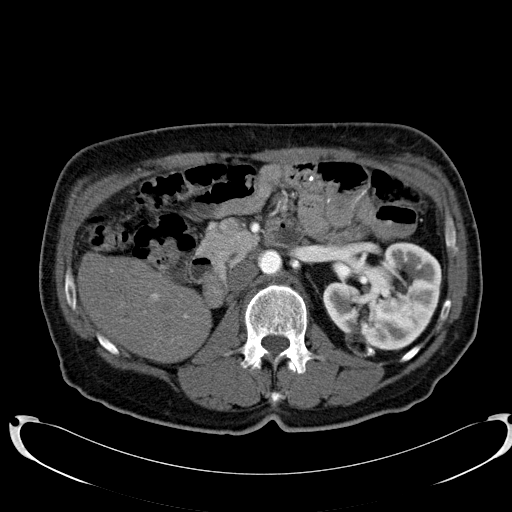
Picture 1: Contrast-enhanced CT (arterial phase), axial slice, soft-tissue window (W 400, L 90).
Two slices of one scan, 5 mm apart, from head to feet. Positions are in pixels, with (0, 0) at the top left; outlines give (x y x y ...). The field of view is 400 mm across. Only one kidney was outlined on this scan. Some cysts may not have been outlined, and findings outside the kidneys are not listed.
The picture shows the region outlined as a mass in the upper pole of the left kidney, outline (351 331 358 331 364 335 368 345 368 354 358 355 349 348 345 339 346 333). The picture shows the left kidney, 97 × 72 mm; outline (411 243 430 252 441 269 439 298 429 322 420 334 404 347 383 349 369 345 359 330 346 333 326 312 323 300 325 287 359 270 367 263 377 263 392 244).
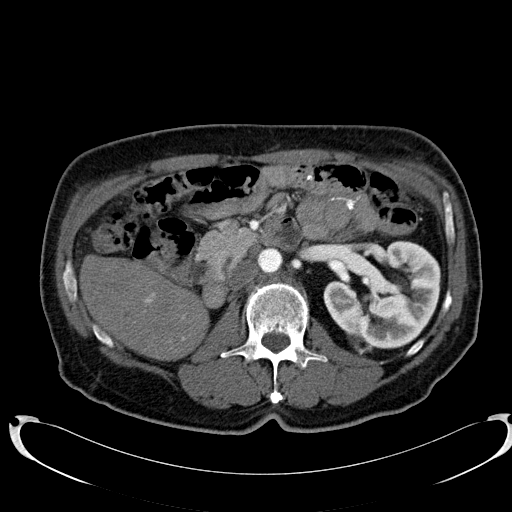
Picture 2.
Region outlined as a mass in the upper pole of the left kidney: outline (360 334 369 342 369 345 358 351 349 344 348 335). Left kidney: 95 × 74 mm; outline (393 242 415 243 435 257 440 269 438 300 430 319 420 333 411 342 398 347 373 347 360 333 348 334 333 320 325 306 325 285 333 280 349 276 350 284 360 299 370 291 358 274 370 263 389 279 395 274 407 281 403 272 388 267 377 259).